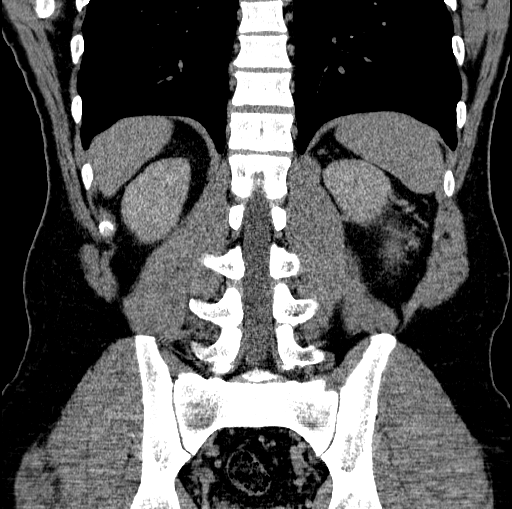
Contrast-enhanced CT (delayed phase), coronal reformat, soft-tissue window.
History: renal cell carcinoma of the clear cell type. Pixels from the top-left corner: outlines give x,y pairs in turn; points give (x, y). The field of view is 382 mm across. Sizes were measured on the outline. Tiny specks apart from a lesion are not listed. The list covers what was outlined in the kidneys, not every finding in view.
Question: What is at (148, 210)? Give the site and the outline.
Answer: Right kidney, 73 × 45 mm; outline (177,157,188,159,189,186,177,223,164,238,154,243,140,243,122,218,121,204,126,188,154,162).
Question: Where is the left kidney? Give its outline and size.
Answer: Outline (358,159,381,169,389,179,392,190,385,217,367,227,342,218,341,210,323,181,322,175,328,163,333,160), 59 × 46 mm.
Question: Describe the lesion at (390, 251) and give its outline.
Answer: Edge of the tumor in the left kidney, 38 × 30 mm; outline (382,219,384,219,384,223,386,220,395,220,402,227,406,227,413,233,414,238,418,240,417,246,409,246,404,250,407,262,403,261,397,266,394,265,391,269,385,267,379,249,381,247,384,239,379,223).